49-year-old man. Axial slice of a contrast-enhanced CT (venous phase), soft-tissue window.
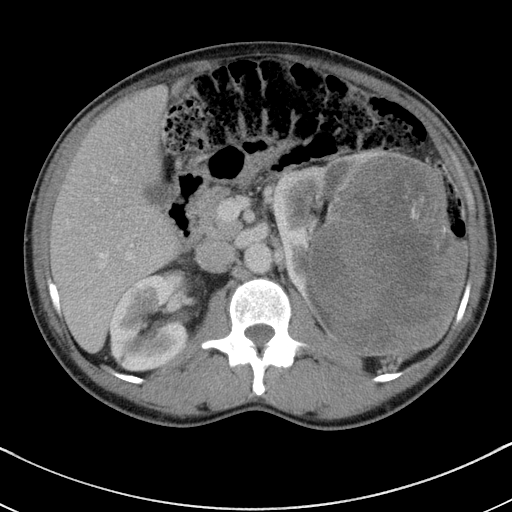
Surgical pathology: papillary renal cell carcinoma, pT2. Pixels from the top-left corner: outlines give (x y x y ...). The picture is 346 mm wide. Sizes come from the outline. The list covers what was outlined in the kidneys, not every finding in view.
FINDINGS:
1. Right kidney: 7.6 cm in long axis; outline (170 271 181 272 185 276 188 304 184 307 188 314 184 324 188 334 187 341 172 359 160 366 143 371 124 369 120 365 124 355 119 357 118 363 116 362 110 345 110 323 116 304 126 290 145 277).
2. The picture shows the left kidney, outline (308 166 325 166 323 189 331 197 332 206 324 220 327 203 324 202 320 213 322 223 313 232 307 247 307 302 287 275 283 246 272 211 273 193 276 183 284 174).
3. The picture shows a left renal mass, 14.4 cm in long axis; outline (373 151 398 152 430 164 440 171 446 196 448 225 457 238 466 244 465 276 446 331 434 345 404 360 390 356 363 356 333 340 318 320 308 299 308 247 313 233 333 205 332 197 324 190 327 165 346 156).